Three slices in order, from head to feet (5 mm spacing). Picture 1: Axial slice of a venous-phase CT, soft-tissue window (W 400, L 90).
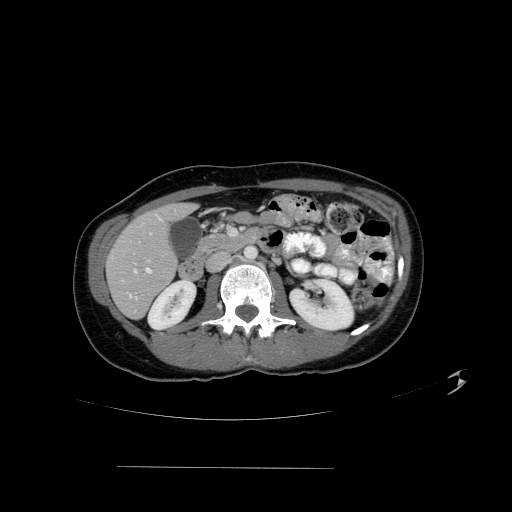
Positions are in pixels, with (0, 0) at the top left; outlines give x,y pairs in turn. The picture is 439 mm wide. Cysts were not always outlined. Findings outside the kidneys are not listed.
| Finding | Details | Position |
|---|---|---|
| Right kidney | 53 × 30 mm, about 210 HU | outline (179,280,190,281,194,283,196,288,196,295,185,318,178,323,159,330,151,328,148,324,147,316,151,305,158,294,170,284) |
| Left kidney | 60 × 42 mm | outline (314,278,325,278,337,283,345,292,352,306,352,323,345,328,327,330,310,324,297,314,290,304,290,291,297,287,302,288,304,283) |
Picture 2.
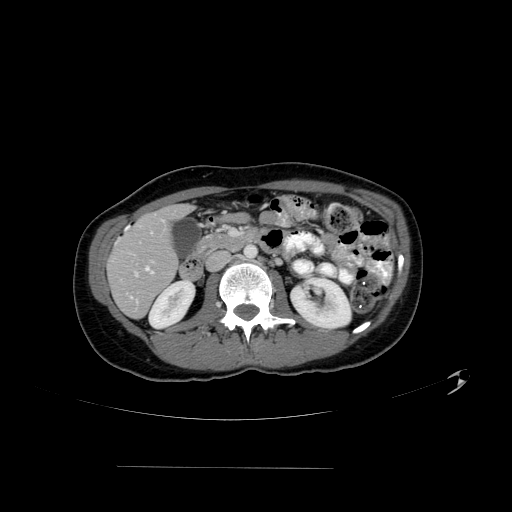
| Finding | Details | Position |
|---|---|---|
| Right kidney | 52 × 29 mm, averaging 215 HU | outline (181,280,192,282,195,288,195,294,184,317,178,322,161,329,151,327,148,315,155,300,163,290,172,283) |
| Left kidney | 58 × 42 mm | outline (312,276,329,279,338,284,344,292,352,314,348,324,336,328,311,324,295,309,290,300,290,291,297,283) |
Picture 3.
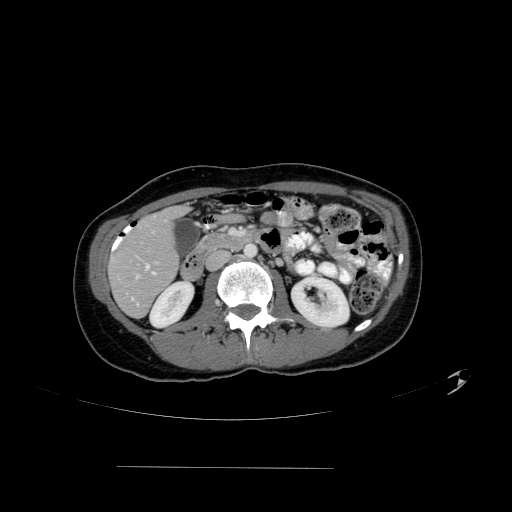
| Finding | Details | Position |
|---|---|---|
| Right kidney | 50 × 28 mm, averaging 215 HU | outline (185,281,192,283,194,293,183,317,162,328,152,326,149,315,158,295,172,283) |
| Left kidney | 56 mm in long axis | outline (315,275,335,283,342,290,349,308,346,323,331,327,313,324,297,311,291,300,290,291,294,283) |